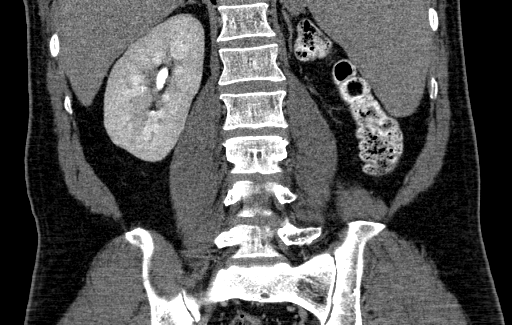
Delayed-phase CT, coronal reformat, soft-tissue window.
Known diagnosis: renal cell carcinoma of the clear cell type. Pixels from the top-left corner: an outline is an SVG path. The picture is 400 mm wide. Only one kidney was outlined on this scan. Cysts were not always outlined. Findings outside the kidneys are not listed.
[{"finding": "right kidney", "details": "12.0 × 6.9 cm", "outline": "M189 14L200 22L204 33L200 84L172 149L160 160L146 161L114 144L104 124V99L109 74L133 42L168 18Z"}]